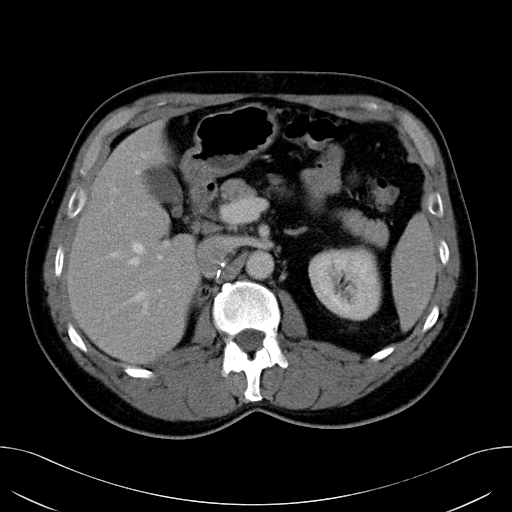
Picture 1: Axial slice of a contrast-enhanced CT (venous phase), soft-tissue window (W 400, L 90).
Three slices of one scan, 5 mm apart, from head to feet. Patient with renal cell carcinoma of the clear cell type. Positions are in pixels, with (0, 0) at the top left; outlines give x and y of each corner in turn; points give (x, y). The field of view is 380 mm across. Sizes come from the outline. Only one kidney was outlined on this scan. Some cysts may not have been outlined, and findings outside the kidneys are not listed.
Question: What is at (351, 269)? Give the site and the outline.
Answer: Left kidney, 63 × 55 mm; <outline>355 246 372 250 376 257 381 281 381 302 378 310 365 319 354 320 336 315 325 308 315 295 308 276 309 262 316 254 327 249</outline>.
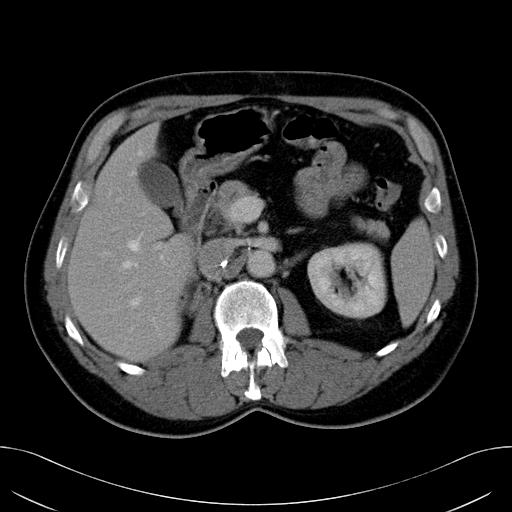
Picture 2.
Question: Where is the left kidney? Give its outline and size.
Answer: <outline>360 242 375 245 382 256 386 299 381 311 365 318 353 318 335 313 320 303 307 274 308 261 314 253 324 248</outline>, 66 × 58 mm.
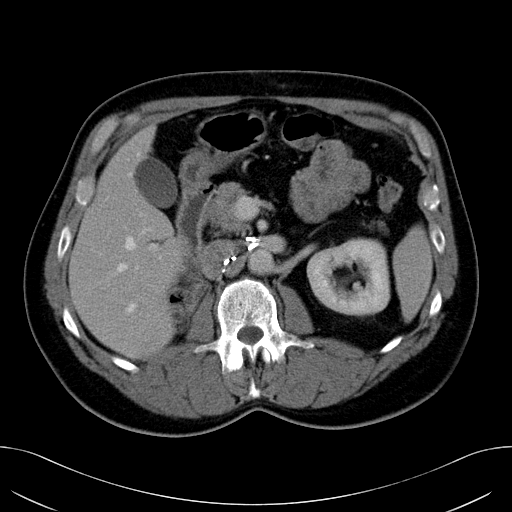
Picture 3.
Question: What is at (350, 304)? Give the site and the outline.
Answer: Left kidney, 67 × 62 mm; <outline>355 237 378 239 386 252 390 296 386 307 376 313 359 316 334 311 322 304 314 295 306 273 307 263 315 252 339 245</outline>.